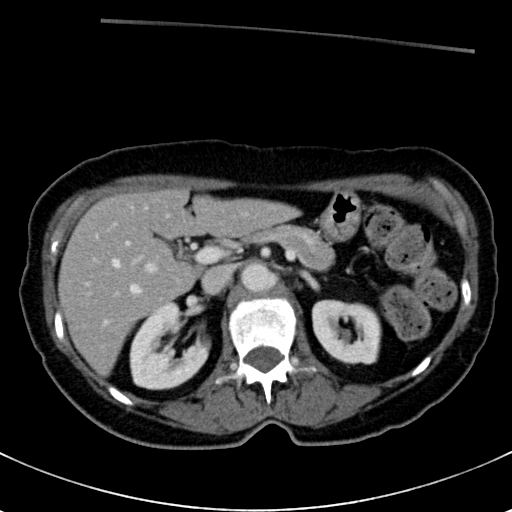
Picture 1: Axial slice of a contrast-enhanced CT (venous phase), soft-tissue window (W 400, L 90).
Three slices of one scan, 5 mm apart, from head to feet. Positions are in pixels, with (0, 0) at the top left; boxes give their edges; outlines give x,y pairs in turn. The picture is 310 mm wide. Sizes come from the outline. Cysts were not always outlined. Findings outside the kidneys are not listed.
The picture shows the right kidney, 56 × 46 mm; outline (166,303,175,303,186,319,172,343,175,356,180,356,182,349,199,336,204,346,209,345,206,361,197,373,175,387,140,387,132,379,131,343,141,324,157,308). The left kidney is seen (51 × 38 mm, about 170 HU); outline (322,300,358,302,377,313,380,341,375,362,345,363,326,352,313,331,312,309,315,302).
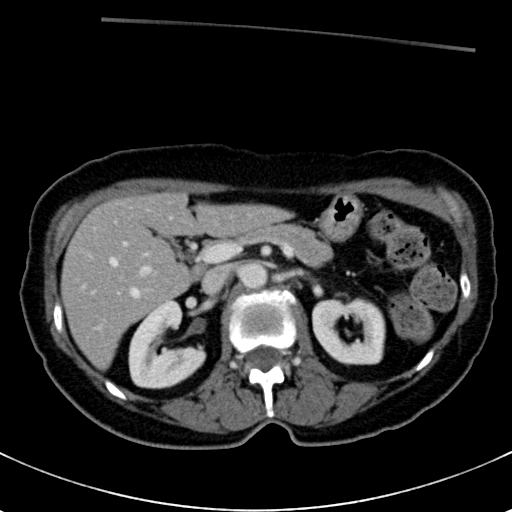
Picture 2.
The picture shows the right kidney (part 1 of 2), 57 × 45 mm, about 185 HU; outline (175,301,182,313,180,325,176,330,168,329,164,342,156,351,160,352,164,347,174,349,199,345,205,352,205,359,195,372,170,387,140,387,134,384,130,375,131,339,137,327,162,303). The right kidney (part 2 of 2) is seen; box (left=186, top=329, right=191, bottom=336). Left kidney (part 1 of 2): 5 mm in long axis; box (left=345, top=329, right=349, bottom=336). The picture shows the left kidney (part 2 of 2), 52 × 41 mm, about 180 HU; outline (332,298,345,302,363,298,373,303,382,313,384,322,382,358,371,364,350,364,333,358,313,332,313,307,319,301).
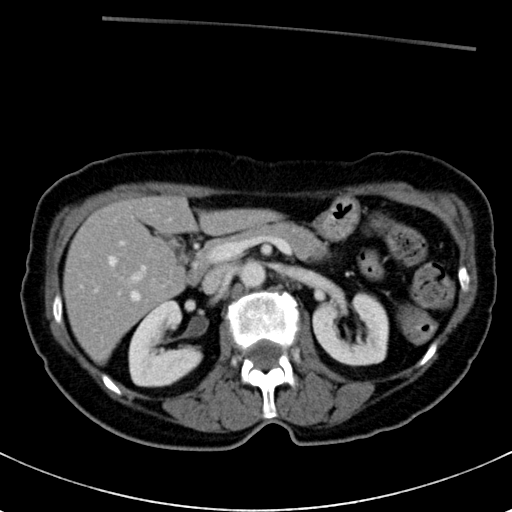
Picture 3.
The right kidney (part 1 of 2) is seen (56 × 44 mm, mean 180 HU); outline (175,301,180,307,181,321,175,330,168,333,170,340,161,346,174,349,182,344,192,345,200,350,201,361,190,372,170,384,158,387,137,385,132,380,129,370,131,338,139,324,150,311,163,302). The picture shows the right kidney (part 2 of 2), box (left=182, top=331, right=188, bottom=337). The left kidney is seen (52 × 45 mm); outline (364,292,380,302,387,315,387,351,382,361,378,363,352,366,337,361,321,347,313,331,312,316,321,303,343,300,349,302,357,293).